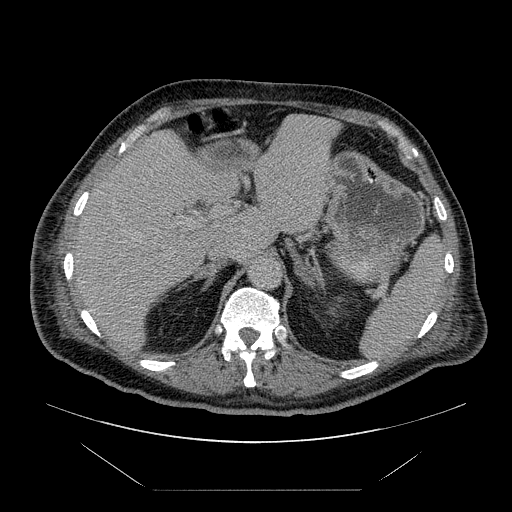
Picture 1: Contrast-enhanced CT, axial slice, soft-tissue window.
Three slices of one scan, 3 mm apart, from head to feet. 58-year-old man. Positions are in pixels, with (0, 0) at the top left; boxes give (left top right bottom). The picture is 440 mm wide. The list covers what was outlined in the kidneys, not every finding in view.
FINDINGS:
1. Left kidney (part 1 of 2): 12 × 11 mm; box (327 304 339 317).
2. The left kidney (part 2 of 2) is seen (6 × 5 mm); box (336 297 342 302).
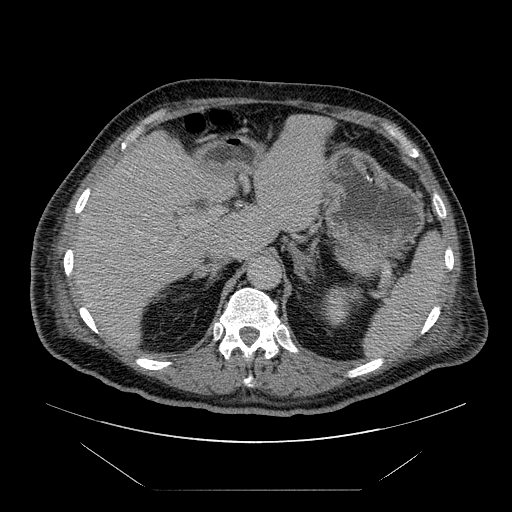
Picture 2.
FINDINGS: The left kidney is seen (41 × 28 mm); box (320 285 362 326).
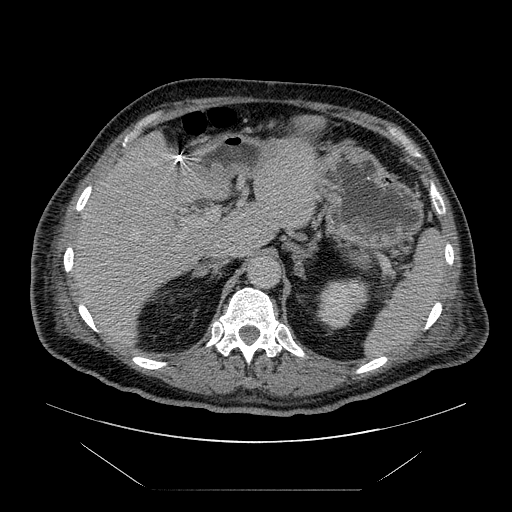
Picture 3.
FINDINGS: The picture shows the left kidney, 52 × 38 mm; box (316 279 368 328).